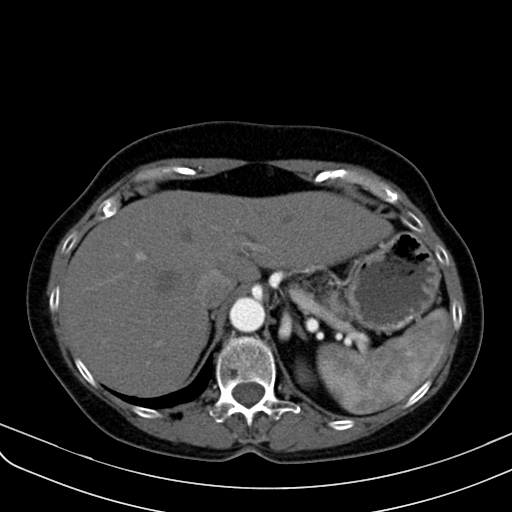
Picture 1: Axial slice of a contrast-enhanced CT (arterial phase), soft-tissue window.
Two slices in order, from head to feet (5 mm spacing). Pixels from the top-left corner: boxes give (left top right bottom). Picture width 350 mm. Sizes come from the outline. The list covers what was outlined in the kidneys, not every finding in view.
[{"finding": "left kidney", "details": "18 × 11 mm", "box": "(296 362 314 384)"}]
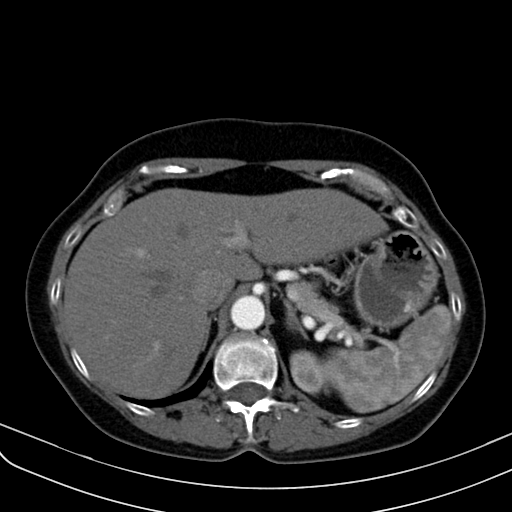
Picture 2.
[{"finding": "left kidney", "details": "35 × 25 mm", "box": "(290 349 329 394)"}]